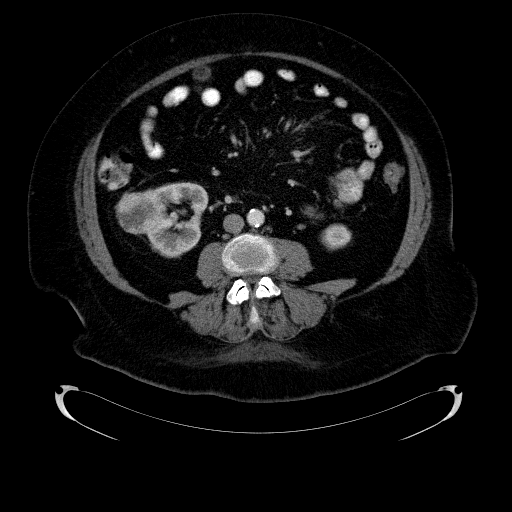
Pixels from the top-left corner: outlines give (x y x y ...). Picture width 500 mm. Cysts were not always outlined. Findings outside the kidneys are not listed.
FINDINGS:
1. The picture shows the region outlined for the tumor in the middle part of the right kidney, outline (151 189 163 205 163 218 160 224 150 233 135 234 124 230 118 223 115 209 116 204 125 192 141 192).
2. Right kidney: 79 × 56 mm; outline (181 182 198 184 206 191 206 207 200 216 200 238 194 247 180 256 163 256 152 249 146 234 155 230 164 218 164 205 151 189).
3. The picture shows the left kidney, 32 × 25 mm, mean 120 HU; outline (331 224 342 224 351 232 351 239 345 246 331 250 327 249 320 241 320 234).
IMPRESSION: Tissue diagnosis of the tumor in the middle part of the right kidney: clear cell RCC.
Axial slice of a contrast-enhanced CT, soft-tissue window (W 400, L 90).